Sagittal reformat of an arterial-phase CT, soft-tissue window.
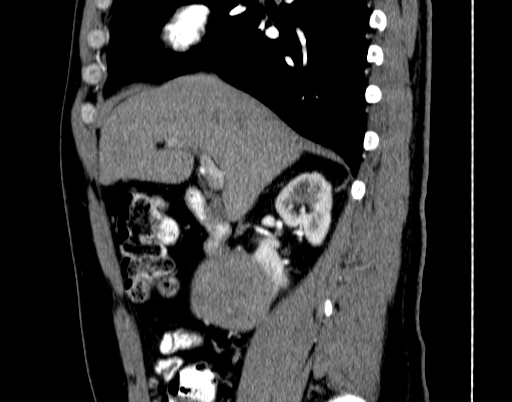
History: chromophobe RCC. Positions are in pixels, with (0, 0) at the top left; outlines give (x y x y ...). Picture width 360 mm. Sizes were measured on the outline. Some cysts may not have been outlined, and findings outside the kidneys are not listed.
A mass in the right kidney is seen (6.1 × 6.0 cm); outline (241 247 266 267 274 281 275 293 267 313 249 330 229 330 207 323 193 312 191 294 195 271 210 254 219 250). The picture shows the right kidney (part 1 of 2), outline (268 230 275 233 279 242 278 253 288 261 288 285 276 291 269 271 253 255). The right kidney (part 2 of 2) is seen (5.3 cm in long axis); outline (300 173 321 173 332 188 331 221 318 245 311 245 304 237 295 235 292 232 292 229 286 226 277 228 274 225 275 220 279 218 275 208 276 197 287 182).